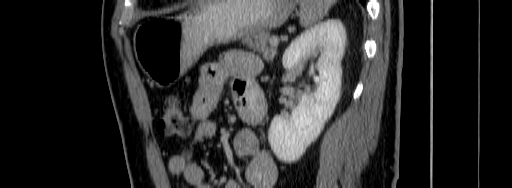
Contrast-enhanced CT, sagittal reformat, soft-tissue window (W 400, L 90).
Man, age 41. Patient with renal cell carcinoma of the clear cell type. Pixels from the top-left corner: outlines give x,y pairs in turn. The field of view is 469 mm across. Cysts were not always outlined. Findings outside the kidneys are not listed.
Left kidney: 14.2 × 5.9 cm; outline (325,19,340,19,345,27,346,42,341,61,341,94,336,108,318,138,299,160,283,162,276,157,268,140,271,120,284,107,283,52,291,40,308,27).